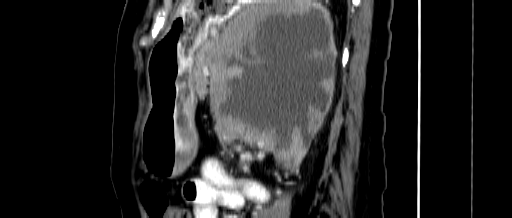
Contrast-enhanced CT, sagittal reformat, soft-tissue window (W 300, L 70).
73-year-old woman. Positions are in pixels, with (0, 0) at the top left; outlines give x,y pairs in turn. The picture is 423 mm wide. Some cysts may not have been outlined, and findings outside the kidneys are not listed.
- Region outlined for the tumor in the left kidney: outline (317,3,327,9,332,22,337,52,331,102,308,150,301,159,294,162,282,162,271,154,238,141,228,144,214,129,210,104,211,71,202,62,200,51,216,28,251,6)
Pathology of the tumor in the left kidney: clear cell renal cell carcinoma.